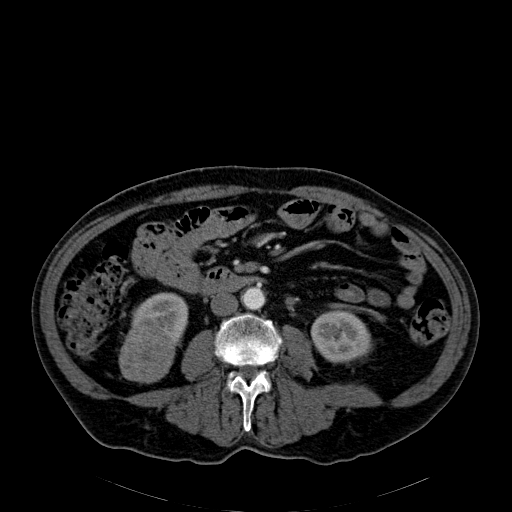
Picture 1: Arterial-phase CT, axial slice, soft-tissue window.
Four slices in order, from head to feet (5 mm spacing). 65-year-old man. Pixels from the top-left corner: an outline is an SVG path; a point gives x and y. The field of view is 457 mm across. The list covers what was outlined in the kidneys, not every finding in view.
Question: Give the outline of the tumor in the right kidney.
Answer: Outline M141 324H154L170 336L175 345V354L167 373L158 381L148 383L125 378L119 366V350L129 329Z, 56 mm in long axis.
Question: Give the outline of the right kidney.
Answer: Outline M159 292L175 293L184 299L187 306L186 327L176 346L170 335L155 323H141L131 328L133 309L145 298Z.
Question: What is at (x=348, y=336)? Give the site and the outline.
Answer: Left kidney, 57 mm in long axis; outline M329 311L352 313L365 324L370 334L371 348L366 355L353 360H327L313 343L311 329L313 321Z.
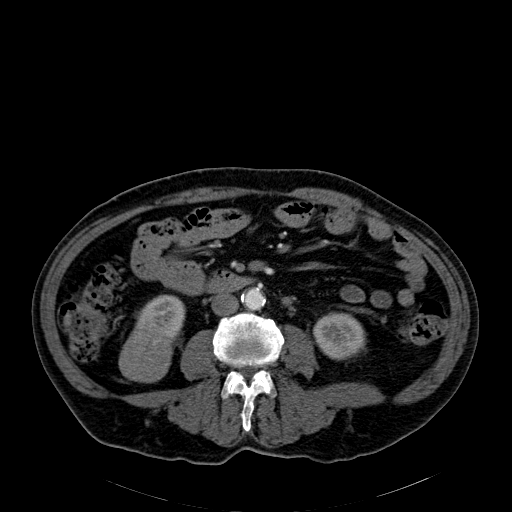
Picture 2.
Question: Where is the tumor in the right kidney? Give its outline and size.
Answer: Outline M135 328H155L169 337L171 341L170 365L165 375L157 381L129 380L119 369V356L122 347Z, 54 × 50 mm.
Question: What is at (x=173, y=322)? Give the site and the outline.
Answer: Right kidney, 49 × 44 mm; outline M163 294L179 298L185 307V316L180 333L172 343L169 337L160 330L152 326H135L136 318L140 308L152 298Z.
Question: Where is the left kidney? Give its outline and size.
Answer: Outline M329 313H347L362 327L365 334V346L359 353L348 358L333 359L320 349L313 336V327L318 319Z, 50 × 43 mm.
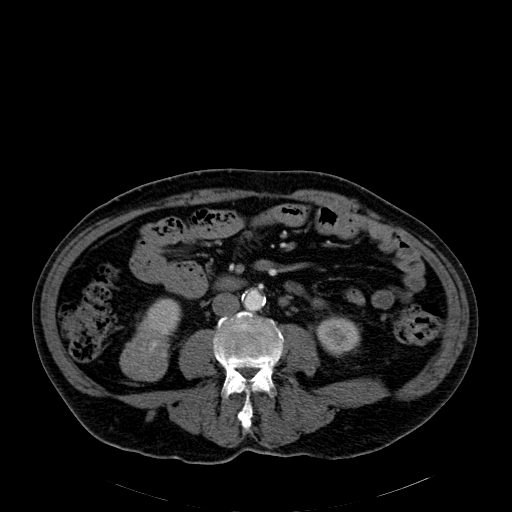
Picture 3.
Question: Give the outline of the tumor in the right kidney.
Answer: Outline M139 329L164 335L169 340V355L165 373L155 381L132 379L124 375L119 365V358L125 344Z, 51 mm in long axis.
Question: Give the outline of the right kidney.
Answer: Outline M158 298H172L179 303L181 307L180 321L169 339L164 335L140 328L136 330L146 308Z, 46 × 35 mm.
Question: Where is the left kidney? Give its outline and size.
Answer: Outline M338 316L347 318L356 323L360 331L359 345L344 355L336 356L329 354L320 344L315 331L319 322L324 319Z, 42 mm in long axis.
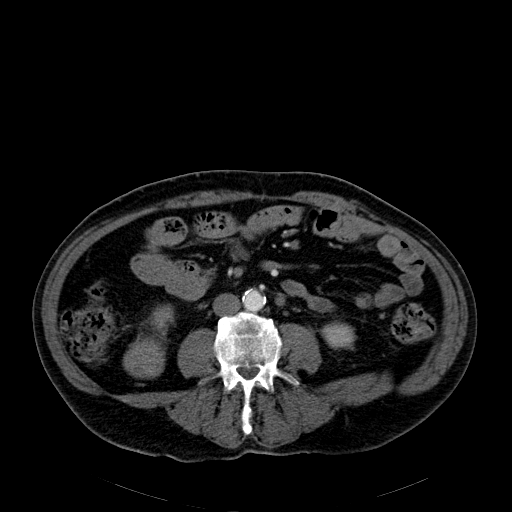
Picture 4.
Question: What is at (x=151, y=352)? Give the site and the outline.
Answer: Tumor in the right kidney, 43 × 38 mm; outline M141 334L156 335L165 346L164 368L159 375L152 378L132 376L124 369L123 365L124 354L129 349V344Z.
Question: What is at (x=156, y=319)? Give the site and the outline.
Answer: Right kidney, 30 × 22 mm; outline M169 303L173 308L174 321L173 323L170 324L165 334H156L151 328L150 315L154 308L158 305Z.
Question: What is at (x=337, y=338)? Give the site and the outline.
Answer: Left kidney, 33 mm in long axis; outline M335 321L348 324L354 330L355 334L353 344L348 348L335 349L330 347L320 332L324 324Z.
The tumor in the right kidney proved to be renal cell carcinoma of the clear cell type.